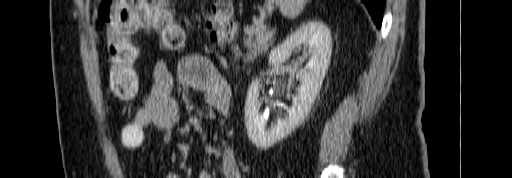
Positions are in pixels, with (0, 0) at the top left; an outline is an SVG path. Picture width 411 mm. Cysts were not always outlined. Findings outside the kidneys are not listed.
- Left kidney: 115 mm in long axis; outline M318 19L330 29L332 38L330 61L319 95L303 124L279 142L266 149H259L250 142L244 120L249 85L267 67L268 54L302 22Z
Contrast-enhanced CT (delayed phase), sagittal reformat, soft-tissue window (W 350, L 50).